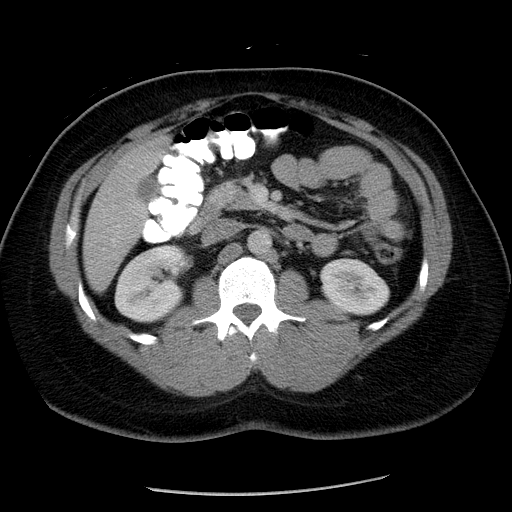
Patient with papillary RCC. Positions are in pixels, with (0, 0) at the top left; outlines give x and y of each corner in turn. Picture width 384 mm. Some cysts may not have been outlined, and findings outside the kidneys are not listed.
The right kidney is seen (67 × 49 mm); <outline>157 246 181 247 186 263 183 274 177 279 183 291 181 303 167 315 152 322 136 321 120 313 114 297 118 278 126 264 140 253</outline>. The left kidney is seen (55 × 40 mm); <outline>341 258 357 259 367 264 388 287 389 295 386 303 375 312 365 315 342 311 324 297 321 290 320 273 327 263</outline>.
Venous-phase CT, axial slice, soft-tissue window.